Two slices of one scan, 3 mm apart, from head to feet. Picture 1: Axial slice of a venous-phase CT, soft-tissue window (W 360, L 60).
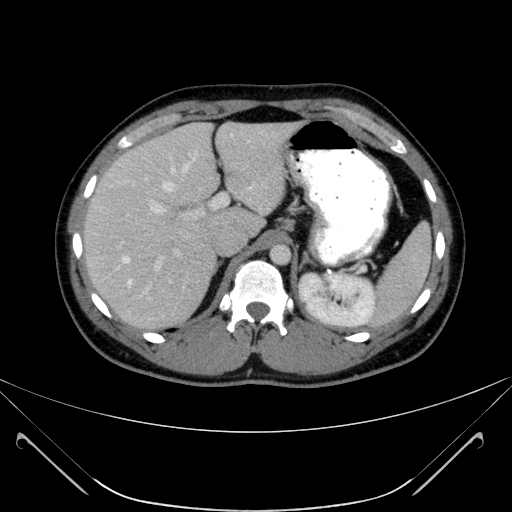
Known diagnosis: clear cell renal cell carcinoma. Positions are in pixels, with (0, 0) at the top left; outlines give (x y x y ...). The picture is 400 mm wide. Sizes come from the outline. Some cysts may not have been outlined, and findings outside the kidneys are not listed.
[{"finding": "left kidney", "details": "65 mm in long axis", "outline": "(329 270 368 277 372 282 375 298 370 322 350 327 329 325 315 319 305 311 300 299 298 286 300 276 308 272 322 273)"}]
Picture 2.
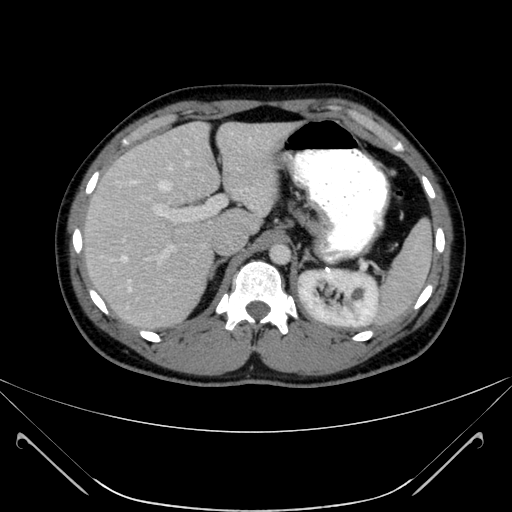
[{"finding": "left kidney", "details": "68 × 49 mm", "outline": "(328 267 359 271 372 276 378 291 378 305 373 322 366 326 347 327 328 325 310 317 302 307 298 293 298 278 301 273)"}]